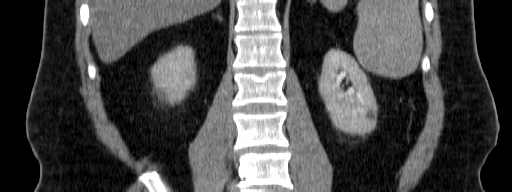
Contrast-enhanced CT, coronal reformat, soft-tissue window (W 360, L 60).
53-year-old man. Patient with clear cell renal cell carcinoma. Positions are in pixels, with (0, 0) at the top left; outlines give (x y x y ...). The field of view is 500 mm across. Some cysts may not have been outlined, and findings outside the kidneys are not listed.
The picture shows the right kidney, 62 mm in long axis, averaging 90 HU; outline (182 44 191 46 194 51 196 82 185 99 172 106 159 101 157 95 153 93 149 70 161 54). The picture shows the left kidney, 92 mm in long axis, mean 105 HU; outline (329 49 341 49 353 56 368 77 378 106 372 132 349 135 333 126 318 90 323 57).